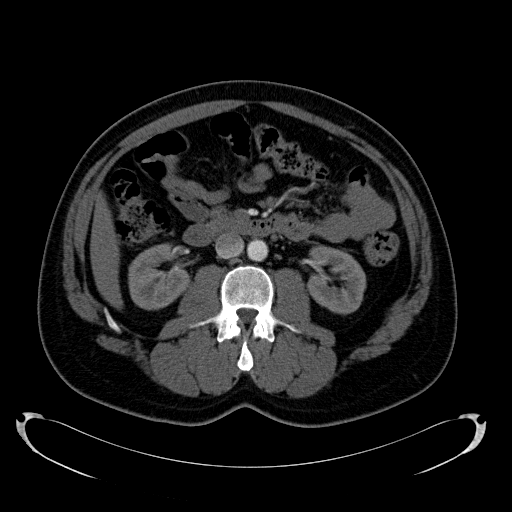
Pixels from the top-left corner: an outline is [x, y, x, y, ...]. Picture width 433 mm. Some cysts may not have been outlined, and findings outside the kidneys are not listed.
The picture shows the right kidney, 6.2 cm in long axis, mean 65 HU; outline [169, 243, 179, 247, 183, 254, 180, 257, 187, 261, 185, 268, 190, 277, 184, 291, 159, 309, 139, 307, 130, 294, 130, 263, 149, 247]. The picture shows the left kidney, 6.5 × 4.9 cm, mean 65 HU; outline [321, 245, 339, 249, 352, 255, 364, 271, 363, 297, 355, 310, 345, 314, 337, 313, 321, 306, 310, 296, 307, 283, 310, 273, 314, 271, 309, 263, 309, 253, 312, 247].
Axial slice of a contrast-enhanced CT (arterial phase), soft-tissue window (W 450, L 110).